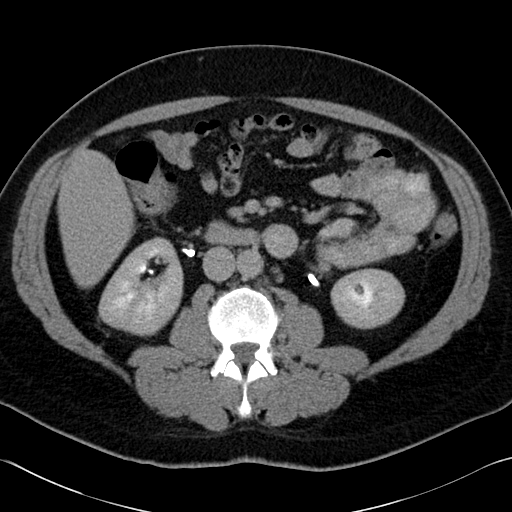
Picture 1: Axial slice of a contrast-enhanced CT (delayed phase), soft-tissue window (W 350, L 50).
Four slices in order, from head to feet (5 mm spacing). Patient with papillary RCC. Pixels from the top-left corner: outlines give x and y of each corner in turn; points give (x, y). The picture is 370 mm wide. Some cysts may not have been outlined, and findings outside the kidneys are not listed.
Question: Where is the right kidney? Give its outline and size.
Answer: <outline>157 237 168 240 176 252 183 272 181 301 172 318 156 333 150 335 133 334 104 323 99 317 99 303 107 283 123 260 145 241</outline>, 75 × 53 mm, about 90 HU.
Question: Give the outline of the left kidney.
Answer: <outline>367 268 389 272 400 282 405 296 401 309 385 324 363 329 348 325 337 316 330 293 338 278</outline>, 55 × 45 mm, about 95 HU.
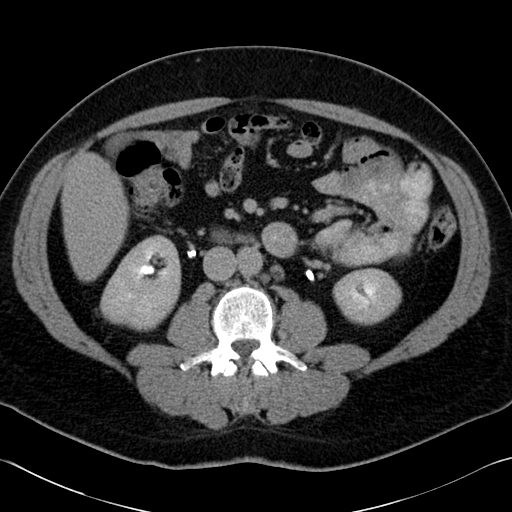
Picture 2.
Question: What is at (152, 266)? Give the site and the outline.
Answer: Right kidney, 74 mm in long axis, about 95 HU; <outline>159 235 174 245 181 267 180 293 170 313 150 330 136 330 105 320 100 309 101 298 121 258 148 237</outline>.
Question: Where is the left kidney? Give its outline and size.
Answer: <outline>374 268 388 273 399 284 401 301 389 316 377 323 353 323 344 317 332 294 333 286 340 277 354 270</outline>, 51 mm in long axis, mean 95 HU.
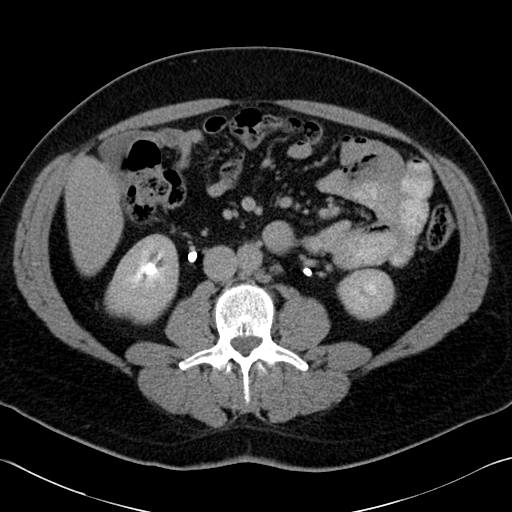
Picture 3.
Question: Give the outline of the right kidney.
Answer: <outline>159 233 168 237 174 245 179 265 176 290 168 307 154 322 144 324 109 313 104 303 105 294 120 259 137 241 149 235</outline>, 70 × 48 mm.
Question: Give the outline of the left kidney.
Answer: <outline>368 268 377 269 386 273 390 278 394 289 394 298 389 308 380 316 371 320 357 319 349 313 337 295 336 287 341 279 353 271</outline>, 43 × 38 mm, about 95 HU.
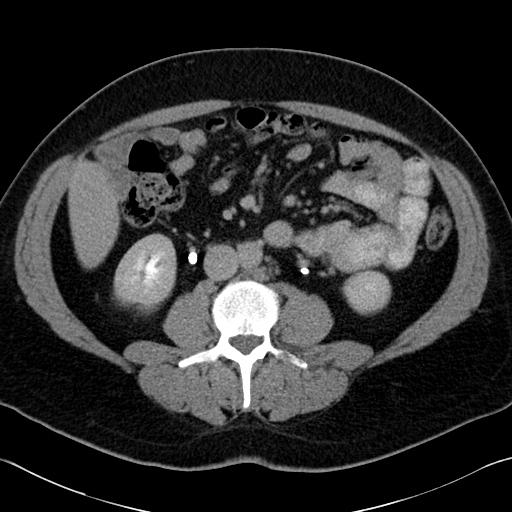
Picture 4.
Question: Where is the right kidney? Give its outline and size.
Answer: <outline>152 233 160 233 171 240 175 251 175 279 170 296 157 309 148 313 117 304 113 299 113 280 120 258 139 239</outline>, 61 mm in long axis.
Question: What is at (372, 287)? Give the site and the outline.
Answer: Left kidney, 37 × 32 mm, averaging 85 HU; <outline>365 270 375 270 387 277 391 289 390 297 386 305 373 313 361 314 349 306 342 294 341 287 346 279 352 274</outline>.